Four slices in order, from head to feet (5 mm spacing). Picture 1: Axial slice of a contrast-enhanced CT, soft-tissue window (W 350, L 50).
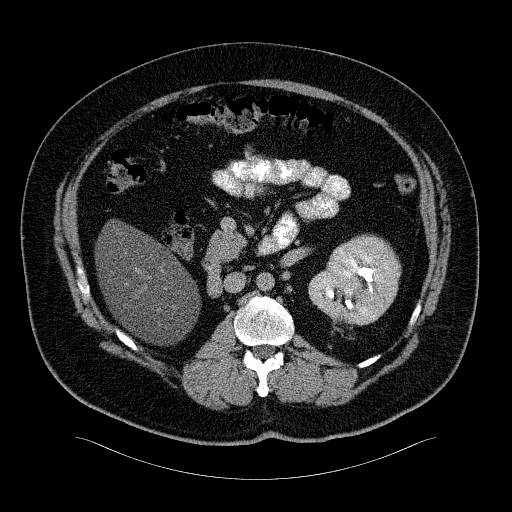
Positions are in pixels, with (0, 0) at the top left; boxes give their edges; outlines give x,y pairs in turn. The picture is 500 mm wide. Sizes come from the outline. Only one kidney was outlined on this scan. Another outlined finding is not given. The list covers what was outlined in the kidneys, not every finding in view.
FINDINGS: The left kidney is seen (96 × 82 mm, about 125 HU); outline (364,234,382,238,388,242,398,257,401,267,395,297,382,315,373,322,358,325,333,321,310,299,308,291,310,280,325,269,333,250,340,244).
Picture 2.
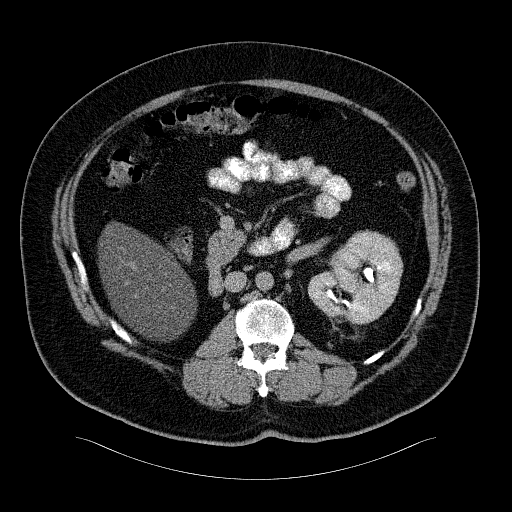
FINDINGS: The left kidney is seen (100 mm in long axis, averaging 135 HU); outline (358,231,375,231,394,240,402,260,402,272,393,301,378,318,357,324,342,315,330,317,310,299,307,288,311,278,329,270,330,257).
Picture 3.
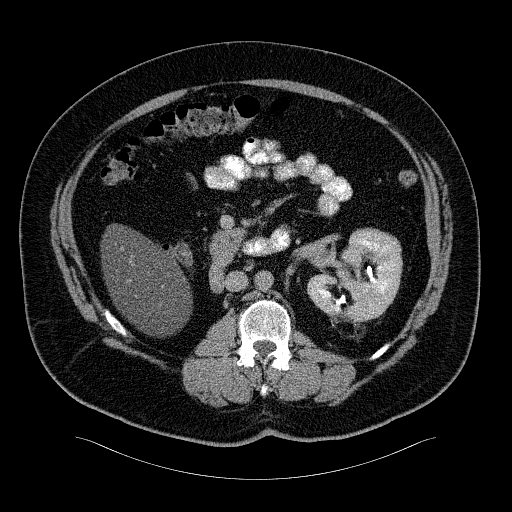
FINDINGS:
1. Region outlined for the mass in the left kidney: box (left=336, top=313, right=348, bottom=319).
2. The left kidney is seen (104 × 76 mm); outline (373,228,395,237,401,248,402,272,397,292,382,314,366,321,354,322,342,312,331,317,316,306,307,292,310,278,322,273,323,270,335,276,335,268,327,262,333,254,335,254,336,259,339,259,340,254,353,231).
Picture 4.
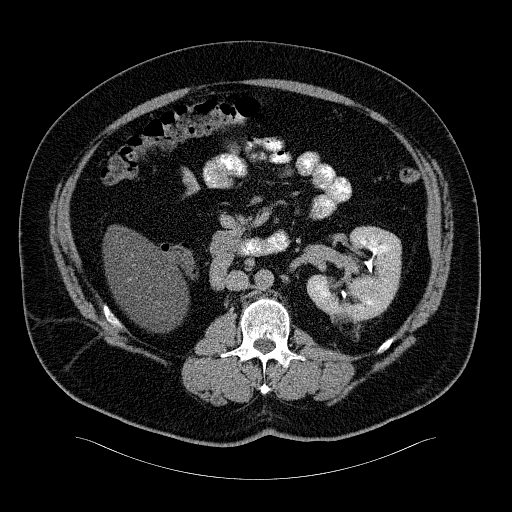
FINDINGS:
1. Left kidney (part 1 of 2): 8 × 6 mm; box (left=320, top=264, right=326, bottom=271).
2. The left kidney (part 2 of 2) is seen (105 × 77 mm); outline (355,227,379,227,395,234,401,245,401,272,395,295,386,310,372,318,355,322,342,314,331,317,310,298,307,292,307,281,316,274,324,274,336,281,343,275,344,269,336,267,327,258,334,252,352,253,346,245,346,241).
3. The picture shows the region outlined for the mass in the left kidney, box (left=336, top=315, right=345, bottom=319).
IMPRESSION: The mass in the left kidney proved to be clear cell RCC.